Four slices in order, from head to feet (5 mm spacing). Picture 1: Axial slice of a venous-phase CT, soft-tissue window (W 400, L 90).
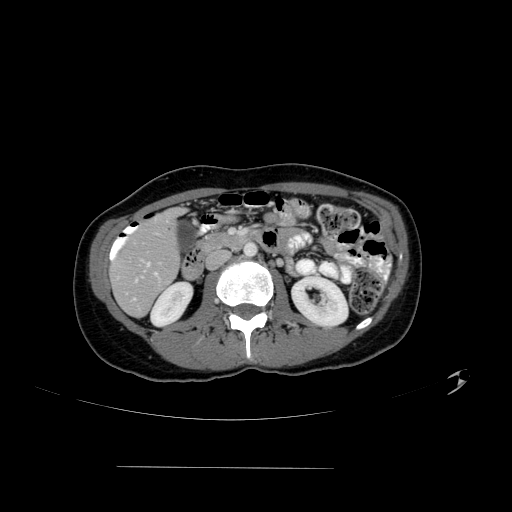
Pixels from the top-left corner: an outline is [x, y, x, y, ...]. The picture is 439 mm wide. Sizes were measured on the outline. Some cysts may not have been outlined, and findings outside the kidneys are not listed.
The picture shows the right kidney, 48 × 26 mm; outline [183, 281, 191, 283, 193, 290, 191, 300, 182, 316, 170, 324, 160, 327, 151, 324, 151, 309, 162, 291, 176, 282]. The left kidney is seen (55 mm in long axis); outline [317, 275, 338, 285, 348, 309, 345, 321, 331, 326, 312, 323, 297, 310, 291, 298, 293, 283, 306, 276].
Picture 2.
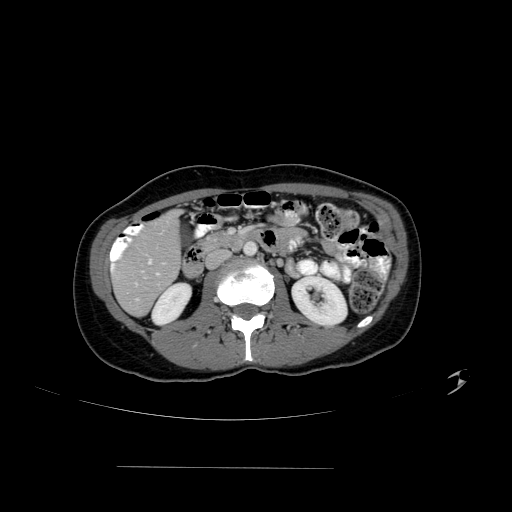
Right kidney: 46 × 25 mm; outline [174, 283, 189, 283, 191, 287, 191, 296, 180, 316, 166, 324, 153, 324, 151, 312, 158, 297]. The left kidney is seen (54 × 38 mm); outline [306, 276, 321, 276, 331, 281, 345, 299, 347, 312, 345, 318, 338, 324, 330, 325, 312, 322, 294, 303, 291, 295, 292, 284].
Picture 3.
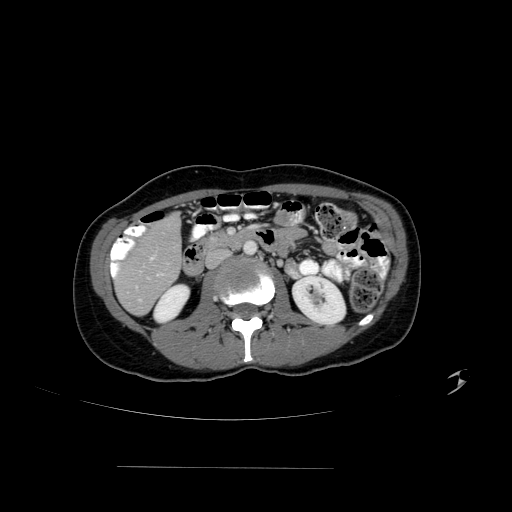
Right kidney: 42 mm in long axis; outline [178, 283, 185, 283, 190, 289, 190, 294, 178, 315, 164, 323, 156, 323, 152, 317, 152, 314, 159, 298, 165, 290, 173, 285]. The picture shows the left kidney, 53 mm in long axis; outline [305, 276, 320, 276, 329, 280, 338, 288, 343, 297, 345, 316, 333, 324, 318, 324, 297, 307, 291, 292, 293, 283].
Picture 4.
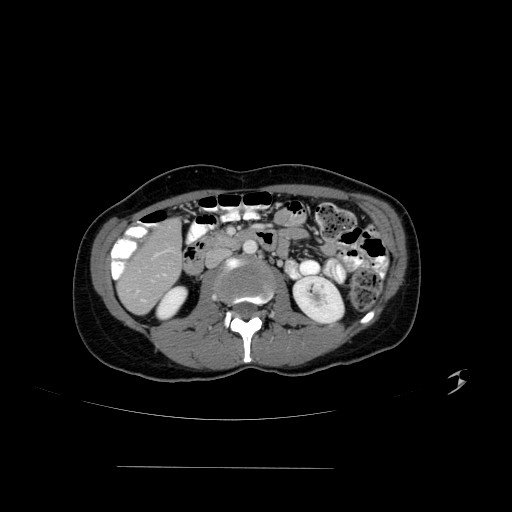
The picture shows the right kidney, 37 × 19 mm; outline [177, 285, 185, 286, 187, 289, 187, 296, 184, 303, 177, 314, 170, 318, 163, 320, 158, 320, 155, 315, 156, 307, 161, 297, 163, 296, 167, 290]. The picture shows the left kidney, 51 × 36 mm; outline [305, 276, 321, 276, 329, 280, 337, 287, 343, 301, 343, 316, 331, 323, 319, 323, 305, 315, 294, 299, 292, 289, 294, 283].